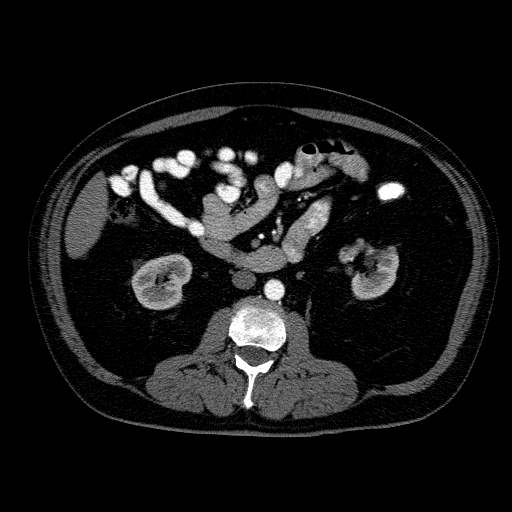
Picture 1: Contrast-enhanced CT, axial slice, soft-tissue window (W 400, L 90).
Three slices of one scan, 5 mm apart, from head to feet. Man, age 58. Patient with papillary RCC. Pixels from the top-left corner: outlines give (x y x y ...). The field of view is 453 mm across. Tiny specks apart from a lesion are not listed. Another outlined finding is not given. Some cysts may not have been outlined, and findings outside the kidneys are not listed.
The picture shows the right kidney, 59 × 47 mm; outline (171 254 180 254 189 259 191 273 189 280 181 287 180 302 169 308 154 309 144 307 137 300 131 279 143 264 151 259). The left kidney (part 1 of 2) is seen; outline (359 239 362 239 363 247 352 260 343 263 339 257 341 248 352 247). The left kidney (part 2 of 2) is seen; outline (389 247 395 248 398 263 392 286 377 297 360 299 356 297 351 285 353 275 358 273 368 276 375 269 378 253).
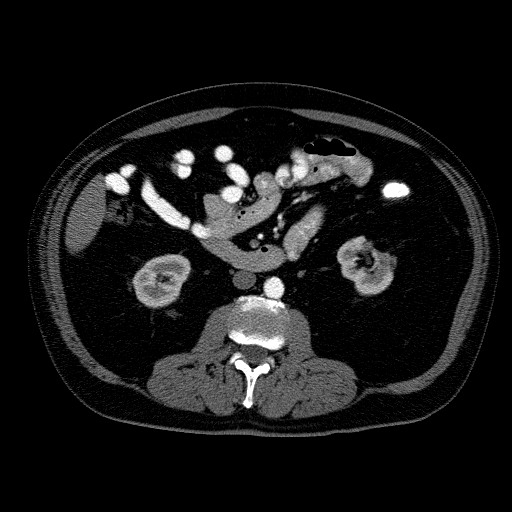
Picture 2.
The picture shows the right kidney, 57 × 42 mm; outline (167 254 179 254 188 259 190 270 174 301 163 306 150 307 137 298 132 281 137 270 149 260). Left kidney: outline (355 237 364 237 375 249 395 258 392 279 382 291 369 295 361 294 353 281 342 274 337 251 345 242).
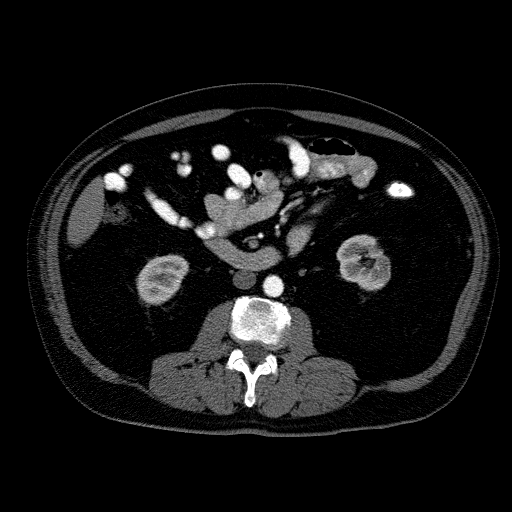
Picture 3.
Right kidney: 54 × 38 mm, about 110 HU; outline (170 254 186 259 188 270 181 281 179 289 168 300 158 304 150 304 139 297 137 275 149 260). Left kidney: 54 × 44 mm; outline (365 235 375 239 378 247 389 260 390 277 384 286 369 291 356 283 342 278 337 251 348 238).